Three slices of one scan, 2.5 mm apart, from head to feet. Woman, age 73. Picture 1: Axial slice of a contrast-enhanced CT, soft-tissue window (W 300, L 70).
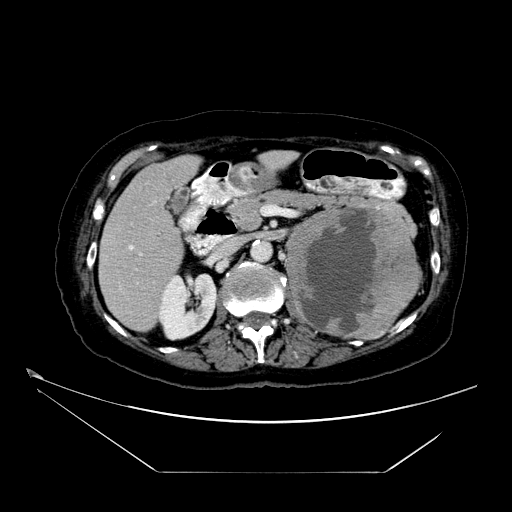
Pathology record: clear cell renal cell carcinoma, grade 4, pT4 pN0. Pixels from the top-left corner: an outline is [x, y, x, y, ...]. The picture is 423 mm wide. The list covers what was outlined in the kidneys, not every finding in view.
- Right kidney: 64 mm in long axis; outline [202, 273, 210, 275, 216, 291, 210, 319, 202, 329, 187, 337, 166, 338, 159, 320, 159, 311, 167, 283, 175, 275, 185, 281]
- Region outlined for the mass in the left kidney: outline [369, 200, 379, 205, 381, 241, 385, 251, 401, 266, 414, 264, 420, 277, 417, 289, 408, 304, 379, 338, 344, 339, 313, 329, 297, 318, 291, 281, 285, 267, 288, 256, 286, 244, 294, 227, 314, 214]
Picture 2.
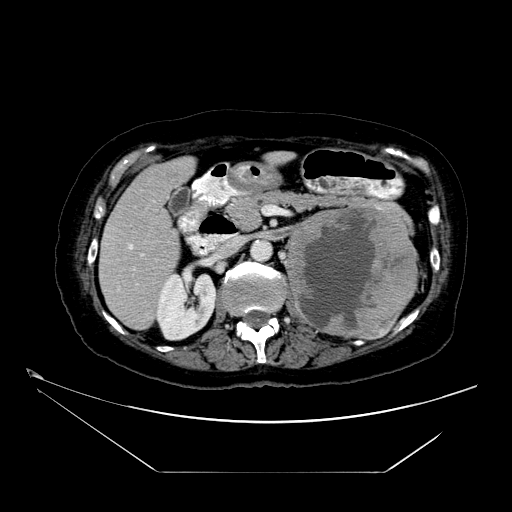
- Right kidney: 64 × 48 mm; outline [204, 273, 210, 275, 215, 297, 209, 319, 201, 329, 183, 339, 165, 339, 156, 318, 164, 282, 173, 274, 188, 279]
- Region outlined for the mass in the left kidney: outline [365, 200, 379, 205, 381, 238, 386, 251, 407, 265, 413, 262, 417, 282, 412, 296, 385, 335, 375, 339, 344, 338, 314, 329, 301, 321, 294, 305, 285, 262, 291, 234, 300, 222, 316, 213]
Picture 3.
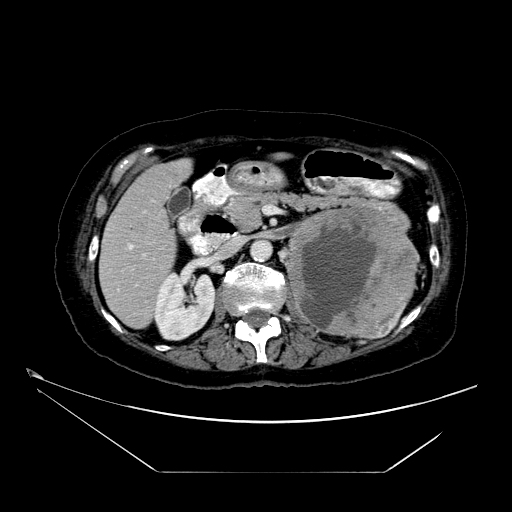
- Right kidney: 65 × 49 mm; outline [173, 272, 193, 279, 206, 274, 214, 290, 209, 318, 201, 329, 183, 339, 164, 339, 154, 318, 157, 294, 163, 281]
- Region outlined for the mass in the left kidney: outline [367, 200, 378, 203, 384, 214, 384, 242, 389, 251, 414, 258, 416, 264, 414, 285, 408, 303, 390, 320, 383, 333, 371, 339, 329, 334, 301, 322, 286, 266, 291, 256, 291, 238, 301, 222, 319, 212]
- Left kidney: outline [400, 312, 398, 320, 394, 328, 385, 336, 377, 338, 383, 333, 383, 330, 387, 327, 390, 320, 394, 319]